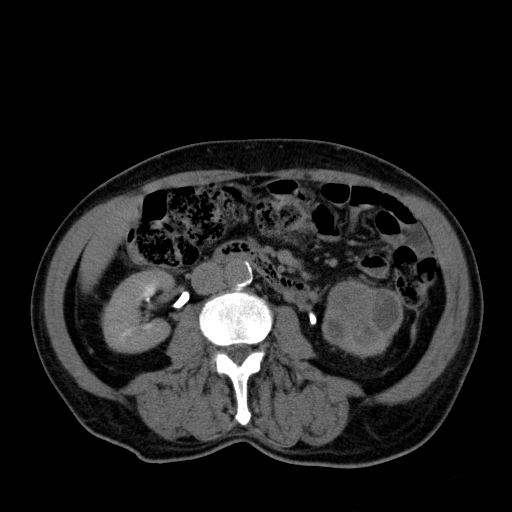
Picture 1: Axial slice of a contrast-enhanced CT (delayed phase), soft-tissue window (W 400, L 90).
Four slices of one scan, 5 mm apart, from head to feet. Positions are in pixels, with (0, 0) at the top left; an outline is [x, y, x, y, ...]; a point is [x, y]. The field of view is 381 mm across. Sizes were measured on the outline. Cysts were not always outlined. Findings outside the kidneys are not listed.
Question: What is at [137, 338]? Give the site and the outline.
Answer: Right kidney, 72 mm in long axis; outline [157, 268, 166, 271, 174, 279, 174, 294, 162, 306, 151, 311, 153, 316, 166, 319, 170, 327, 169, 335, 156, 346, 142, 352, 122, 353, 110, 349, 104, 338, 101, 317, 105, 304, 115, 288, 131, 274, 142, 270].
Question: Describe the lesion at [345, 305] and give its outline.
Answer: Left renal mass, 65 × 56 mm; outline [356, 279, 372, 287, 391, 289, 401, 295, 402, 318, 391, 339, 370, 349, 341, 347, 325, 340, 322, 326, 328, 296, 332, 287, 340, 281].
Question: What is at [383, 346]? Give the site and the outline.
Answer: Left kidney; outline [391, 339, 382, 353, 364, 358, 336, 346, 370, 350].
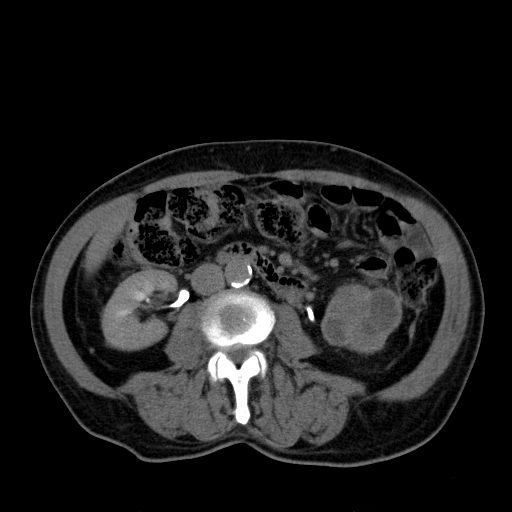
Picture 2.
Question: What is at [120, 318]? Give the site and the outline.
Answer: Right kidney, 72 × 51 mm; outline [148, 268, 164, 270, 173, 274, 177, 289, 173, 297, 164, 302, 171, 303, 171, 307, 150, 311, 160, 317, 169, 313, 165, 319, 167, 334, 152, 345, 139, 350, 125, 351, 108, 346, 101, 325, 101, 313, 119, 282, 129, 275].
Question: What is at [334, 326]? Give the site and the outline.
Answer: Left renal mass, 65 × 56 mm; outline [345, 283, 361, 283, 370, 288, 382, 286, 401, 296, 400, 322, 380, 349, 357, 351, 331, 345, 324, 338, 320, 325, 337, 287].
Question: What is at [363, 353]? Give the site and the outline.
Answer: Left kidney; outline [383, 347, 380, 350, 369, 354, 358, 353, 349, 349, 368, 353, 378, 350].
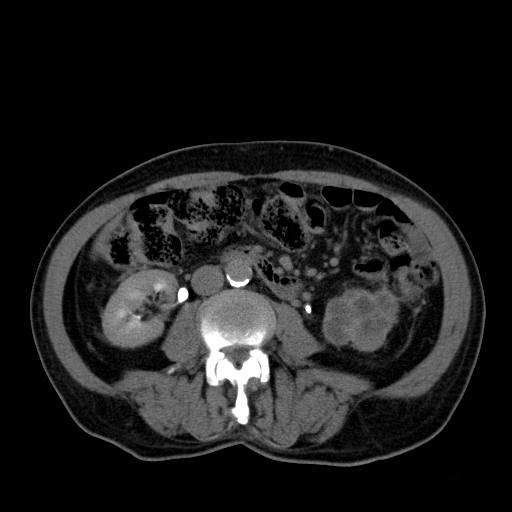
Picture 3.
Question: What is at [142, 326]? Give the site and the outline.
Answer: Right kidney, 70 × 48 mm; outline [145, 269, 161, 269, 173, 273, 178, 285, 173, 307, 164, 324, 162, 334, 152, 341, 133, 348, 119, 347, 106, 341, 103, 334, 101, 313, 119, 283, 130, 275].
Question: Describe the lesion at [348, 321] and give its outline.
Answer: Left renal mass, 62 × 51 mm; outline [359, 287, 373, 291, 384, 287, 397, 297, 397, 322, 388, 332, 384, 344, 373, 351, 361, 351, 349, 344, 336, 346, 327, 342, 324, 336, 323, 321, 327, 303, 346, 288].
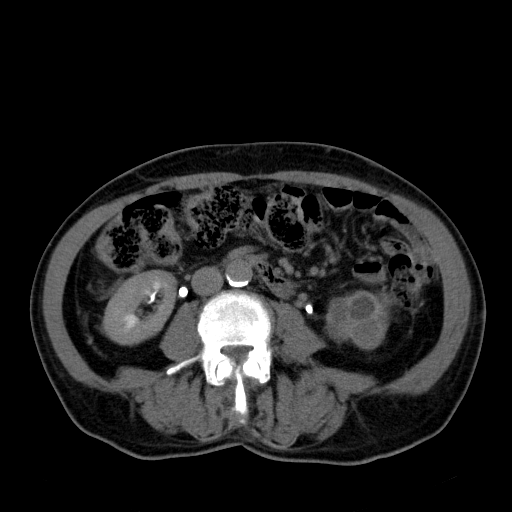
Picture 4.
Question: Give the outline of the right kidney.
Answer: Outline [153, 269, 171, 273, 177, 283, 177, 297, 170, 314, 156, 335, 134, 345, 122, 345, 103, 333, 102, 321, 105, 308, 121, 283, 133, 275], 68 mm in long axis.
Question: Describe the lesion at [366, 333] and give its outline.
Answer: Left renal mass, 58 mm in long axis; outline [357, 290, 374, 293, 383, 291, 394, 296, 389, 323, 381, 344, 367, 350, 350, 340, 339, 343, 329, 338, 325, 328, 328, 306, 332, 297].
The left renal mass proved to be chromophobe RCC.